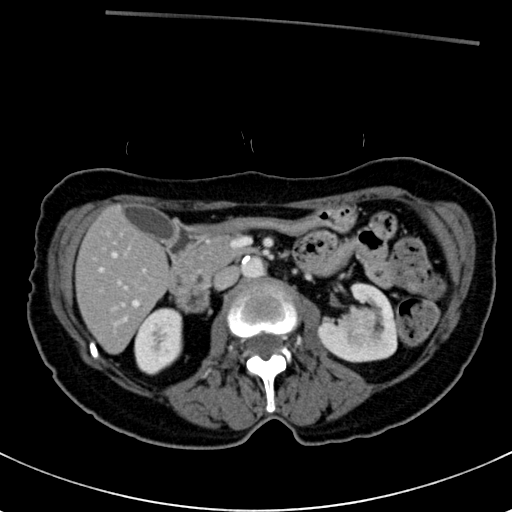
Picture 1: Axial slice of a contrast-enhanced CT (venous phase), soft-tissue window (W 400, L 90).
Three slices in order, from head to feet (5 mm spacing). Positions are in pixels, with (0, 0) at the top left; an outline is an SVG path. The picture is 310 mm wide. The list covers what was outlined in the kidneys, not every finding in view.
The picture shows the right kidney, 4.3 × 3.0 cm, mean 195 HU; outline M160 308H172L180 313L182 319L181 352L175 362L153 374L142 372L137 367L135 358L136 334L141 324L151 313Z. Left kidney: averaging 190 HU; outline M357 282L377 288L387 297L392 307L397 347L388 357L365 362L347 361L329 351L318 336L319 326L328 318H338L339 330L345 341L354 348L369 344L382 330L378 315L370 308L353 306L348 310L350 305H359L350 291V287Z. A mass in the middle part of the left kidney is seen (2.8 × 2.5 cm, averaging 135 HU); outline M352 307L370 308L377 315L382 327V330L373 341L361 347L350 346L345 341L338 325V318Z.
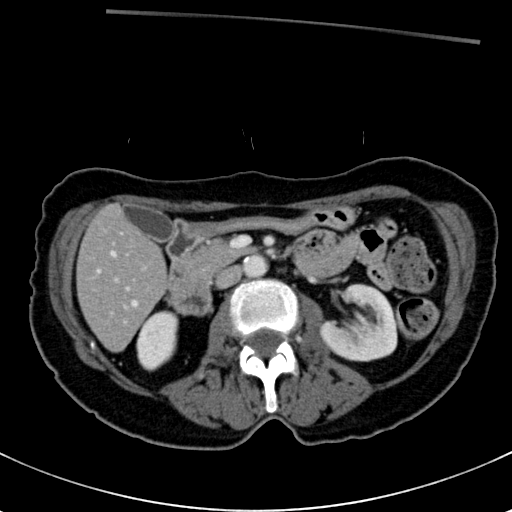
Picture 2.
The right kidney is seen (3.8 cm in long axis, about 200 HU); outline M157 312L174 313L177 319L174 353L155 369L142 367L137 357L136 343L142 326Z. The picture shows the left kidney, 4.9 cm in long axis, about 170 HU; outline M361 284L374 287L387 298L392 307L397 345L387 356L369 361H353L339 356L324 342L321 334L323 322L352 318L353 311L357 309L352 303L348 304L343 300V292L348 286Z. Edge of the mass in the middle part of the left kidney: 1.7 × 1.3 cm; outline M358 316L370 317L372 318L373 321L372 328L367 336L358 338L348 330L347 324Z.
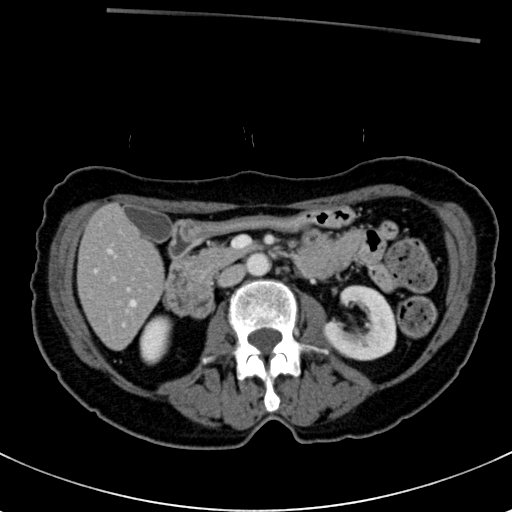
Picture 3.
The picture shows the right kidney, 3.1 cm in long axis; outline M164 316L169 318L171 323L169 346L159 361L151 364L146 363L142 359L140 352L141 334L152 318Z. The left kidney is seen (4.8 cm in long axis); outline M358 285L373 288L384 296L392 310L395 342L393 349L383 356L372 359H356L344 356L333 348L324 333V327L334 318L346 324L347 328L354 326L362 328L366 316L358 306L345 307L339 302V296L345 287Z.
Pathology of the mass in the middle part of the left kidney: clear cell RCC.